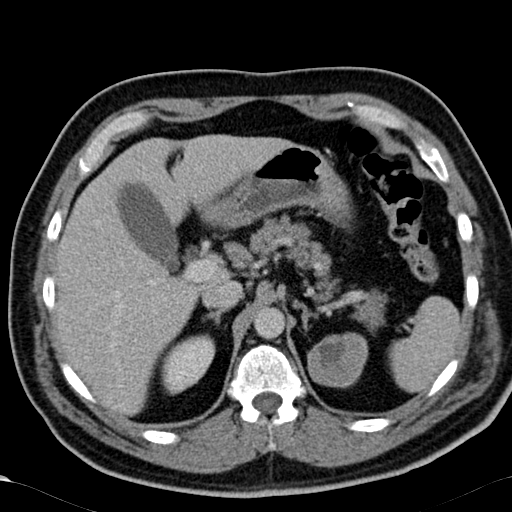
Picture 1: Contrast-enhanced CT, axial slice, soft-tissue window (W 350, L 50).
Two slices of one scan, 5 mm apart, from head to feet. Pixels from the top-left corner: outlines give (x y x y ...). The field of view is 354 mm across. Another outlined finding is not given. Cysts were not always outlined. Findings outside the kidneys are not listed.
- Right kidney: 49 × 30 mm; outline (197 335 209 335 212 338 215 351 212 361 201 378 181 392 174 394 167 393 162 382 162 367 167 351 183 339)
- Mass in the upper pole of the left kidney: 46 × 38 mm; outline (354 333 363 337 367 346 367 356 354 384 340 387 312 381 307 361 312 346 331 335)
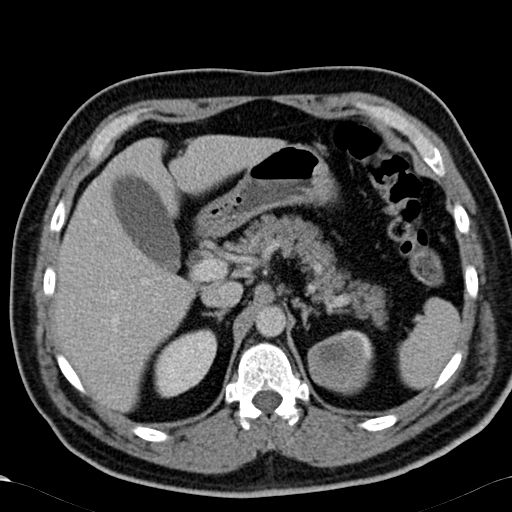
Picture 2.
- Right kidney: 58 mm in long axis; outline (202 329 212 331 216 339 216 353 203 379 175 396 159 396 154 384 154 364 160 350 182 334)
- Mass in the upper pole of the left kidney: 47 mm in long axis; outline (346 332 362 337 372 358 369 379 359 391 350 394 333 391 313 381 308 365 308 351 311 346 325 338)
- Left kidney: outline (346 330 353 330 365 334 372 346 372 356 370 350 362 337 355 332 342 332)
Tissue diagnosis of the mass in the upper pole of the left kidney: chromophobe RCC.